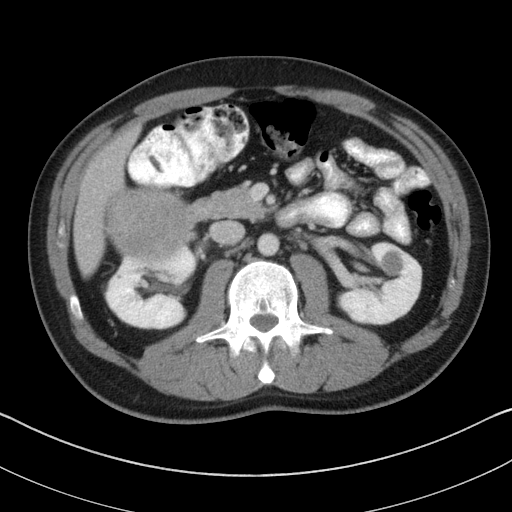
Picture 1: Axial slice of a contrast-enhanced CT (venous phase), soft-tissue window (W 400, L 50).
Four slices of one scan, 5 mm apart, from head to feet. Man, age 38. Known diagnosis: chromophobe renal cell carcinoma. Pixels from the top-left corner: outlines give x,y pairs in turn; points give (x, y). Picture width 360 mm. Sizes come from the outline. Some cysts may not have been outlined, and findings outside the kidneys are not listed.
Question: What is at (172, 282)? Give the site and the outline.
Answer: Right kidney, 7.2 × 6.3 cm; outline (189,245,196,265,189,279,189,288,181,296,186,311,182,322,162,330,141,329,125,323,113,314,104,299,104,292,122,256,154,267,170,260,182,247).
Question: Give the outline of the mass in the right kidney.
Answer: Outline (135,188,174,192,188,205,194,216,194,240,159,265,148,266,120,255,111,242,106,227,107,210,112,197,116,193), 6.5 × 5.5 cm, mean 85 HU.
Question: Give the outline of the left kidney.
Answer: Outline (387,242,398,246,415,258,421,268,420,290,414,305,401,317,384,324,360,323,352,320,337,303,338,294,345,289,342,285,349,273,357,271,356,265,358,263,363,264,368,270,360,274,382,279,389,277,364,256,368,248,374,243), 6.5 × 5.5 cm.
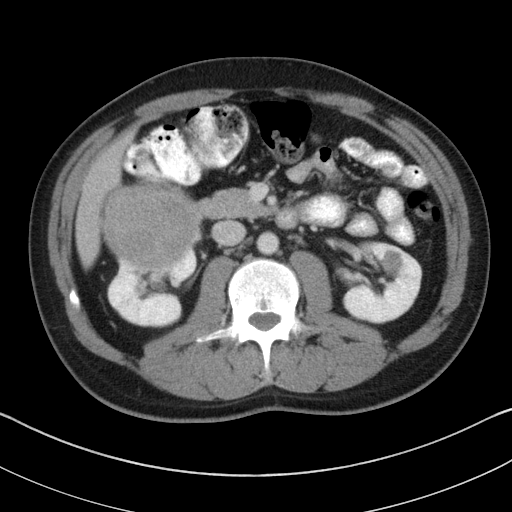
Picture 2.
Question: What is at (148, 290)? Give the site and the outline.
Answer: Right kidney; outline (191,247,194,248,196,267,188,287,169,289,178,296,181,305,180,317,175,322,163,326,142,326,127,321,111,306,107,290,117,272,117,260,136,270,164,272,175,265).
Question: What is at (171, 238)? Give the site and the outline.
Answer: Mass in the right kidney, 7.4 × 6.5 cm, averaging 85 HU; outline (135,183,150,183,156,186,171,184,179,187,193,200,201,216,199,229,201,238,182,260,167,270,141,270,116,259,102,234,104,200,113,190).
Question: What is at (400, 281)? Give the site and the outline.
Answer: Left kidney, 6.2 cm in long axis; outline (370,241,400,247,418,261,421,271,419,290,412,305,400,316,378,323,353,317,342,301,348,289,346,280,350,272,357,270,360,247).
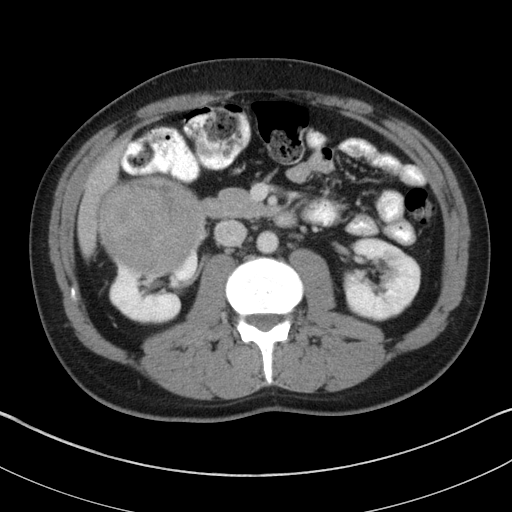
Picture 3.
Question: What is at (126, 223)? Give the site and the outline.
Answer: Mass in the right kidney, 7.8 cm in long axis, mean 80 HU; outline (162,178,182,184,195,194,205,219,205,236,180,268,163,274,134,273,118,265,100,242,98,213,102,197,116,184,133,179).
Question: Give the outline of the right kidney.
Answer: Outline (196,250,196,270,191,284,179,295,180,308,176,318,161,323,141,323,125,317,111,303,109,289,116,275,116,264,134,274,157,276,180,268).
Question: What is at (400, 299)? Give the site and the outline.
Answer: Left kidney, 6.0 cm in long axis; outline (378,239,399,247,418,264,418,290,411,304,396,316,373,320,354,314,347,305,343,288,344,273,354,269,372,270,374,267,368,262,360,263,353,259,353,244,358,240).
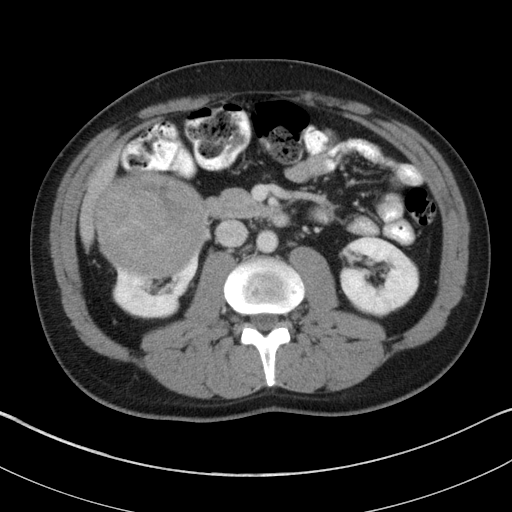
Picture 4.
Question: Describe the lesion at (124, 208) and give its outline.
Answer: Mass in the right kidney, 8.3 × 7.5 cm, mean 80 HU; outline (144,174,171,176,190,184,201,196,207,215,209,237,180,271,161,278,135,276,115,268,102,254,97,238,95,209,100,194,117,178).
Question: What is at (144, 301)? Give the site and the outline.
Answer: Right kidney; outline (198,253,196,271,188,289,179,299,177,310,172,315,163,318,136,317,127,313,114,301,112,291,116,282,115,269,134,277,160,279,181,271).
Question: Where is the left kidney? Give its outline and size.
Answer: Outline (359,238,379,238,394,244,415,263,418,272,418,286,412,297,402,306,383,316,360,311,341,289,340,271,347,263,343,255,344,248), 5.9 × 5.2 cm.